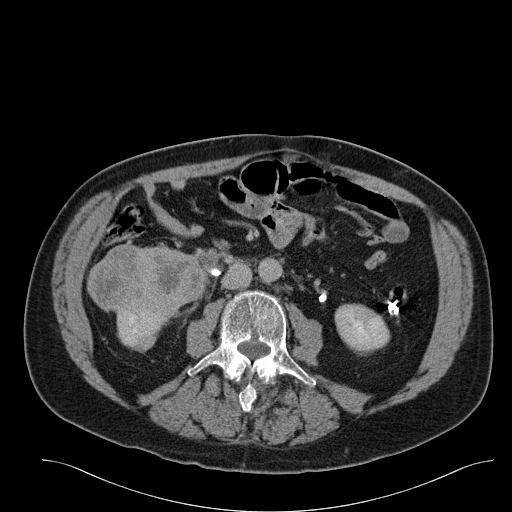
Picture 1: Contrast-enhanced CT (delayed phase), axial slice, soft-tissue window.
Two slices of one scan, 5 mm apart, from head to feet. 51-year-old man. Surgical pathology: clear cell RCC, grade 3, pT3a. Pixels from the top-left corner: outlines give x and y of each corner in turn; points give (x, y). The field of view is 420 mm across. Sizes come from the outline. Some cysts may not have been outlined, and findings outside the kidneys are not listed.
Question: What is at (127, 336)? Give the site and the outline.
Answer: Right kidney, 44 × 29 mm; <outline>115 313 129 313 167 322 159 331 154 345 144 351 139 351 123 345 117 337</outline>.
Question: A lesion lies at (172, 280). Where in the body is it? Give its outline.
Answer: Tumor in the right kidney, 112 mm in long axis; <outline>129 243 142 248 165 245 187 254 213 251 218 256 218 266 210 270 202 297 181 306 177 315 168 320 130 312 105 311 92 300 87 289 87 277 91 267 101 261 107 251</outline>.
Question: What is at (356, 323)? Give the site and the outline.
Answer: Left kidney, 51 mm in long axis; <outline>342 304 362 304 382 316 387 326 389 342 370 353 357 353 347 347 336 330 336 308</outline>.
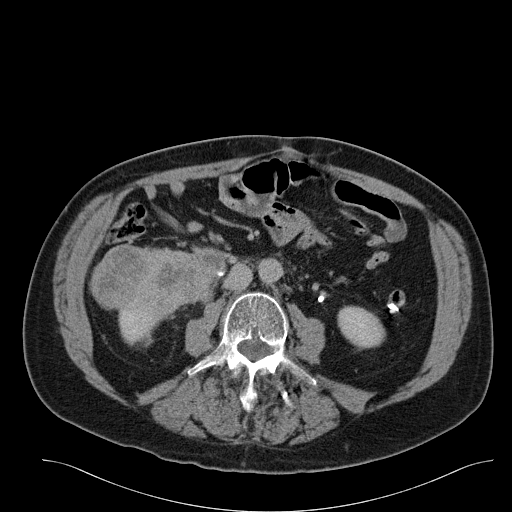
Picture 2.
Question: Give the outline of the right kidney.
Answer: <outline>118 312 137 312 161 319 151 334 152 342 146 345 138 343 129 345 125 343 120 332</outline>, 37 × 31 mm.
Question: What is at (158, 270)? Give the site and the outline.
Answer: Tumor in the right kidney, 115 mm in long axis; <outline>124 244 190 253 197 248 209 247 222 251 225 255 226 271 214 288 212 300 206 303 199 301 181 305 162 319 143 312 106 309 95 300 89 284 95 266 107 251</outline>.
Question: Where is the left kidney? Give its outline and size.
Answer: <outline>352 305 362 307 376 315 385 331 383 341 378 346 358 348 352 344 342 335 337 325 337 314 339 309 344 306</outline>, 45 × 31 mm.